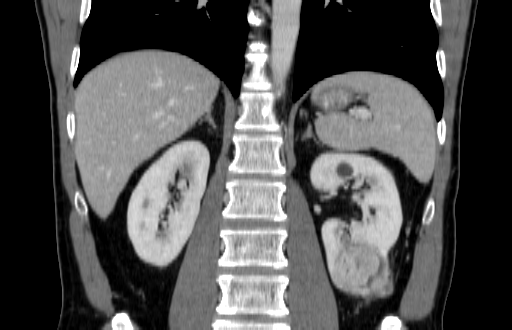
TECHNIQUE: Coronal reformat of a contrast-enhanced CT, soft-tissue window (W 400, L 90).
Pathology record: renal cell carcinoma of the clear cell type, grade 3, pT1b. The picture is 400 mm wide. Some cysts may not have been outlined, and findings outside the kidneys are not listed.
FINDINGS:
1. The right kidney is seen (105 × 54 mm).
2. Left kidney.
3. Tumor in the left kidney: 53 mm in long axis, about 125 HU.